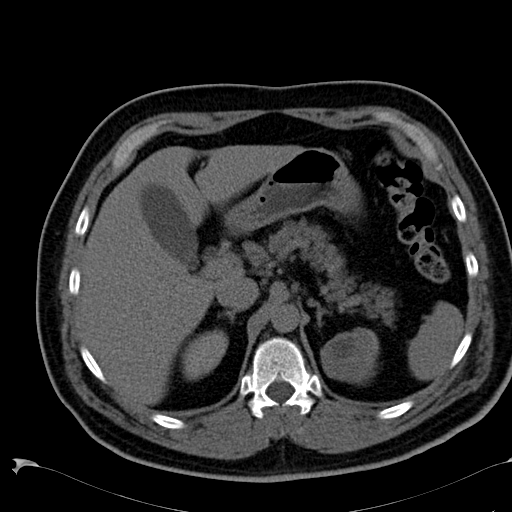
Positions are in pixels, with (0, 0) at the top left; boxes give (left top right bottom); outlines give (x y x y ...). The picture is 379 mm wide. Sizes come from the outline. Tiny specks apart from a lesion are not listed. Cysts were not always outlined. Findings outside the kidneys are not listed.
The right kidney is seen (46 mm in long axis); outline (215 329 222 330 226 334 228 342 225 353 219 363 208 374 198 379 190 380 185 379 181 368 181 355 188 341 206 331). A tumor in the upper pole of the left kidney is seen (46 × 42 mm); outline (363 328 369 330 378 343 376 361 377 366 375 375 367 383 352 383 329 377 325 373 320 351 324 343 336 334). The left kidney is seen; box (370 330 377 339).
Pathology of the tumor in the upper pole of the left kidney: chromophobe RCC.
Axial slice of a delayed-phase CT, soft-tissue window.